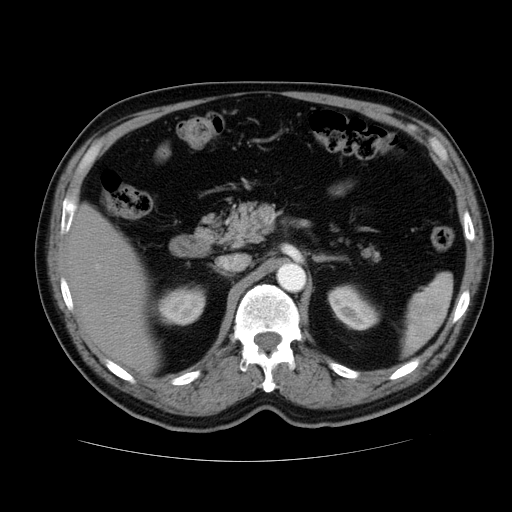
Picture 1: Contrast-enhanced CT, axial slice, soft-tissue window (W 350, L 50).
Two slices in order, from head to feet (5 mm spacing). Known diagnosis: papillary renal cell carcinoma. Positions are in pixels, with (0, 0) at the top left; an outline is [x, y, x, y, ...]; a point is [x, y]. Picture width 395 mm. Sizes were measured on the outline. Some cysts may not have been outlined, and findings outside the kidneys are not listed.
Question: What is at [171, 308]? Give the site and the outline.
Answer: Right kidney, 4.2 × 3.1 cm, about 90 HU; outline [184, 286, 198, 286, 204, 290, 205, 303, 203, 310, 192, 323, 186, 325, 169, 325, 159, 320, 157, 301, 166, 291].
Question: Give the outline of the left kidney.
Answer: Outline [342, 285, 354, 286, 379, 312, 378, 322, 364, 330, 348, 328, 335, 316, 328, 298, 329, 292], 4.4 cm in long axis, about 100 HU.
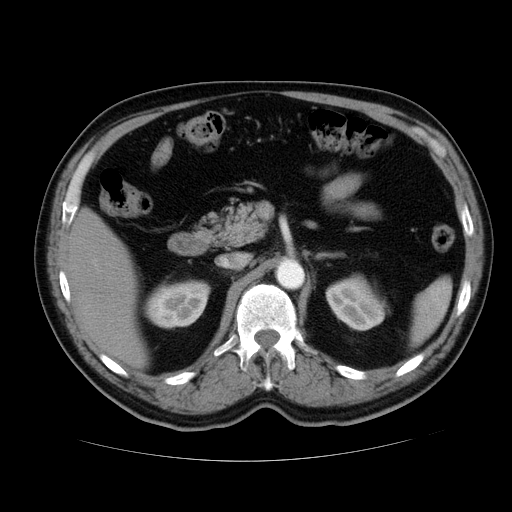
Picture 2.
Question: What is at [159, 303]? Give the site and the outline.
Answer: Right kidney, 5.5 × 3.7 cm, about 95 HU; outline [191, 279, 204, 281, 210, 287, 202, 314, 188, 326, 168, 329, 158, 327, 144, 314, 147, 297, 162, 283].
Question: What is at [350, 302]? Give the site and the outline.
Answer: Left kidney, 5.0 cm in long axis, mean 90 HU; outline [357, 273, 364, 275, 379, 296, 384, 298, 387, 306, 383, 321, 363, 331, 352, 329, 337, 319, 326, 296, 327, 289, 333, 283].